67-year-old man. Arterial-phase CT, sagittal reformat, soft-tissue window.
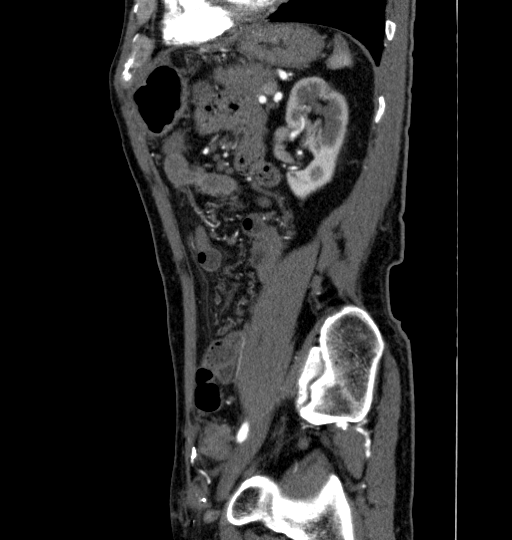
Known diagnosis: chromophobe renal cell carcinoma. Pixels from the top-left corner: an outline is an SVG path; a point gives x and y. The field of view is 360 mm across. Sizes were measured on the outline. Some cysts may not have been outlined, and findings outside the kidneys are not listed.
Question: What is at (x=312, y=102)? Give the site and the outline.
Answer: Left kidney, 8.7 cm in long axis; outline M308 77H319L345 97L348 108L347 129L331 181L300 198L292 193L286 178L287 170L296 159L295 150L300 146L301 137L287 138L286 107L295 82Z.